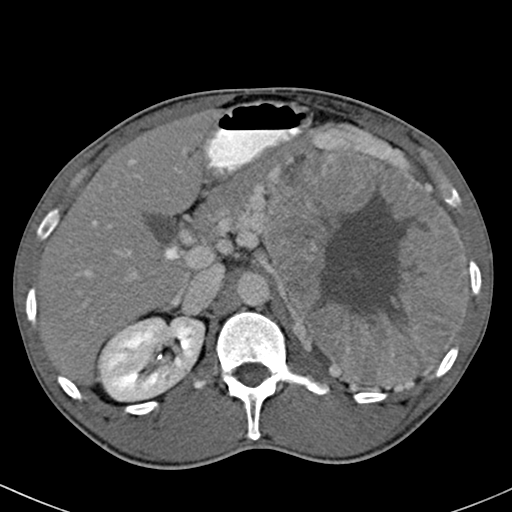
Picture 1: Axial slice of a contrast-enhanced CT, soft-tissue window (W 450, L 110).
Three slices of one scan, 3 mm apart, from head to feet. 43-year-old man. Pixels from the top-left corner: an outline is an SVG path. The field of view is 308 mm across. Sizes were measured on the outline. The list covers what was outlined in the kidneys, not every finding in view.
FINDINGS:
1. The picture shows the right kidney, 73 × 46 mm; outline M180 315L200 320L205 325V338L195 364L180 382L165 392L137 402H119L103 389L98 377V358L107 340L120 330L142 319L159 317L168 323Z.
2. Region outlined for the mass in the left kidney: outline M313 154H353L368 161L371 167H378V171L385 169L409 173L415 181L422 184L448 213L463 244L469 300L463 323L453 342L442 354L433 370L402 387L359 388L330 372L327 358L314 347L302 327L294 323L275 276L262 236L269 197L283 172Z.
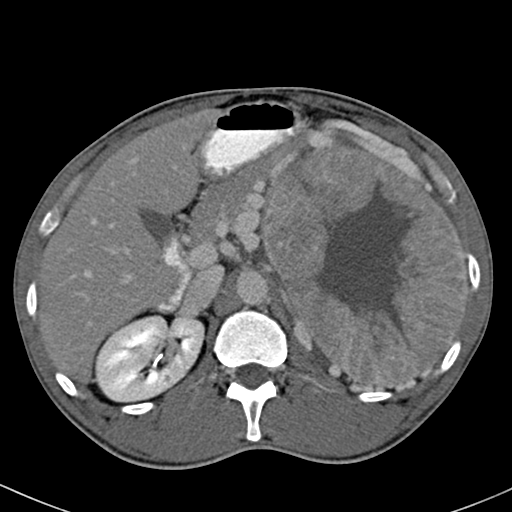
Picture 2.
FINDINGS:
1. Right kidney: 74 mm in long axis; outline M149 315H161L169 324L177 317L193 318L202 322L205 334L195 363L178 383L152 398L123 403L106 397L98 387L95 374L98 351L108 336L133 320Z.
2. Region outlined for the mass in the left kidney: outline M342 149L363 156L360 162L380 177L399 172L432 197L449 217L458 234L468 286L463 319L458 332L434 368L404 387L375 385L360 388L332 367L295 321L284 298L283 285L265 253L262 227L270 183L280 169L310 152Z.
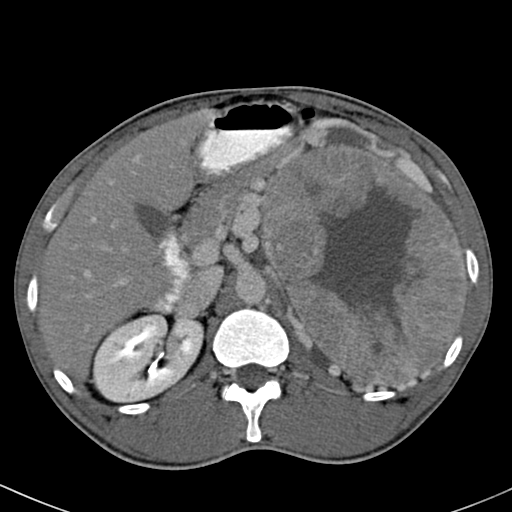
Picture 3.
FINDINGS:
1. The picture shows the right kidney, 75 × 48 mm; outline M149 314L162 315L169 328L177 318L197 320L202 324L203 339L195 362L182 379L162 393L136 402L118 403L98 392L92 378L93 360L102 340L120 325Z.
2. Region outlined for the mass in the left kidney: outline M329 146L359 149L369 157H361V161L378 169L380 175L387 177L386 180L394 183L400 177L432 198L446 213L460 246L466 281L459 328L447 345L439 364L405 387H361L329 363L300 328L283 285L265 256L262 225L268 179L278 166L299 152Z.
IMPRESSION: Pathology of the mass in the left kidney: chromophobe renal cell carcinoma.